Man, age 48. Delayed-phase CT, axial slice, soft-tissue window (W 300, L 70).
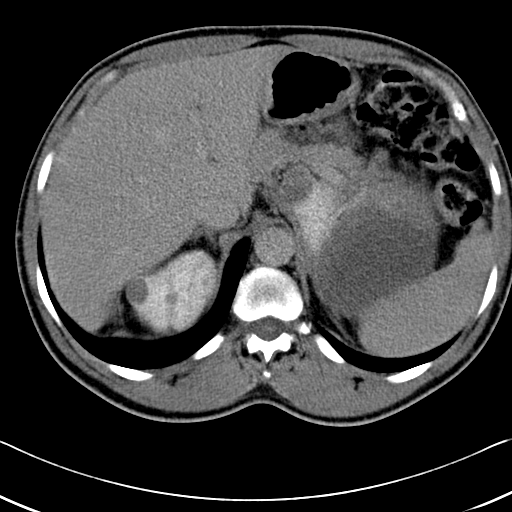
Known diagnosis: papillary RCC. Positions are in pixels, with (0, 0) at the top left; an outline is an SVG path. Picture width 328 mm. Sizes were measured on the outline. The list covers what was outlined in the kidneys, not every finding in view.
FINDINGS:
1. Right kidney: 6.2 × 4.3 cm, about 115 HU; outline M193 250H203L217 264L219 270L218 286L210 303L191 326L166 334H158L140 321L131 304L142 303L149 295V287L145 280L140 277L155 271L180 254Z.
2. A tumor in the left kidney (part 1 of 2) is seen (3.7 × 3.2 cm); outline M302 164L316 178L327 184L302 204L295 214L288 208L276 205L270 193V186L279 179L287 165Z.
3. Tumor in the left kidney (part 2 of 2): 11.1 × 8.2 cm, mean 35 HU; outline M381 150L386 153L390 170L424 181L431 191L438 220L434 261L431 272L395 294L375 302L351 319L334 314L316 292L311 275L308 243L314 245L343 203L341 194L331 184L354 186L377 182L378 177L369 169V160L372 153Z.
4. Left kidney: mean 110 HU; outline M329 184L341 194L342 203L319 239L314 244H310L304 238L296 214L302 204L313 196L316 192L323 190Z.